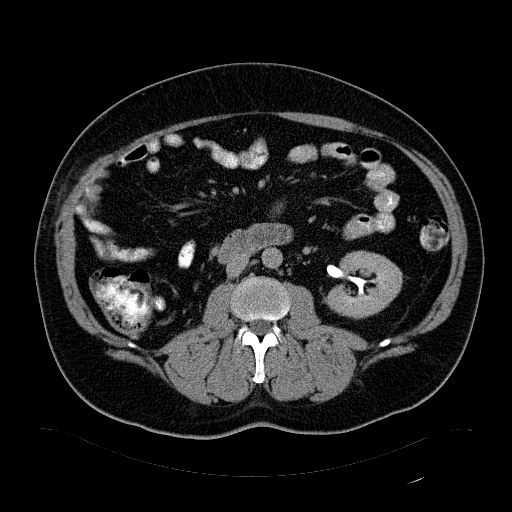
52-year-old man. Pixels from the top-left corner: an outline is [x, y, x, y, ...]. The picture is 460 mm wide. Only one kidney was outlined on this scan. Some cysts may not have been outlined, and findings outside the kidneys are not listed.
FINDINGS: Left kidney: 74 mm in long axis, about 100 HU; outline [353, 251, 368, 251, 385, 256, 401, 272, 401, 287, 396, 297, 381, 310, 360, 318, 341, 315, 331, 310, 324, 300, 333, 286, 343, 283, 346, 287, 354, 291, 352, 295, 356, 295, 358, 289, 354, 283, 350, 280, 343, 280, 338, 276, 341, 272, 339, 267, 340, 261, 347, 253].
Contrast-enhanced CT (delayed phase), axial slice, soft-tissue window (W 360, L 60).